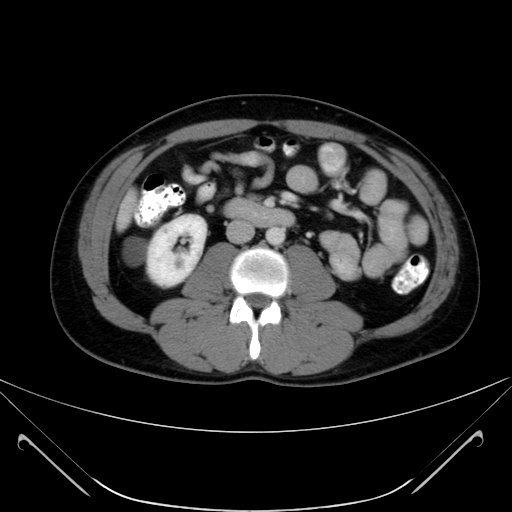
Picture 1: Contrast-enhanced CT (venous phase), axial slice, soft-tissue window (W 360, L 60).
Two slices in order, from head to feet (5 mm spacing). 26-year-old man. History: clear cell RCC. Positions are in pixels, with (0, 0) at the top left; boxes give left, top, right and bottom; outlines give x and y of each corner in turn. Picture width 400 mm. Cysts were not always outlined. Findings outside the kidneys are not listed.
Cyst in the right kidney: 23 × 20 mm, about 5 HU; <outline>131 237 144 239 147 243 146 258 144 261 136 265 128 264 123 252 126 239</outline>. The right kidney is seen (65 × 43 mm); <outline>185 213 198 214 204 218 207 227 200 259 179 284 168 288 157 286 145 272 147 241 156 228</outline>.
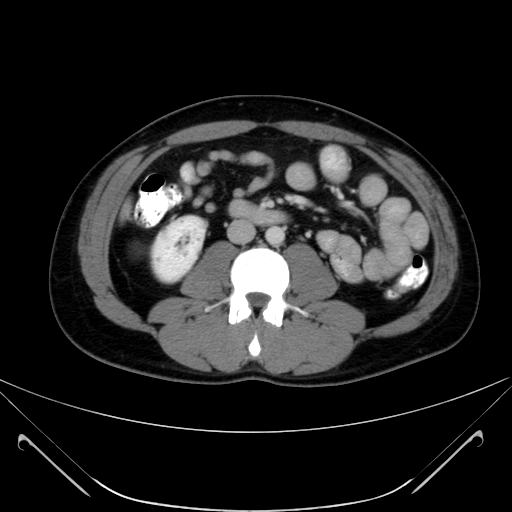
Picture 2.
The picture shows the outer part of the cyst in the right kidney, 10 × 6 mm; <box>134 243 144 253</box>. The picture shows the right kidney, 61 × 38 mm, mean 165 HU; <outline>185 214 204 218 207 226 202 251 196 263 175 283 165 284 158 281 150 268 148 251 159 228</outline>.